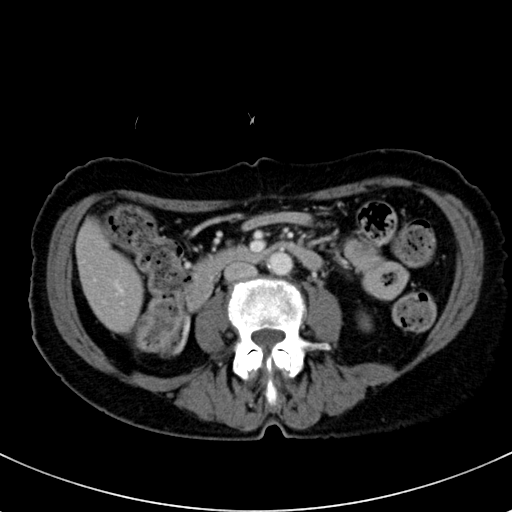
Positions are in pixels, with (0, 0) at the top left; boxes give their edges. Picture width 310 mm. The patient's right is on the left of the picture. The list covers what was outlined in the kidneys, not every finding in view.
- Left kidney: 1.2 × 0.7 cm, averaging 25 HU; box (left=359, top=313, right=370, bottom=330)
Axial slice of a contrast-enhanced CT (venous phase), soft-tissue window (W 400, L 90).